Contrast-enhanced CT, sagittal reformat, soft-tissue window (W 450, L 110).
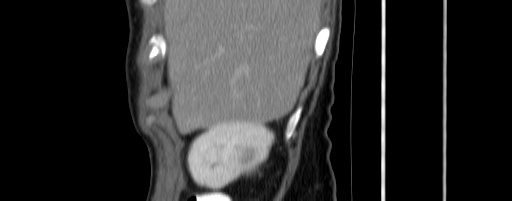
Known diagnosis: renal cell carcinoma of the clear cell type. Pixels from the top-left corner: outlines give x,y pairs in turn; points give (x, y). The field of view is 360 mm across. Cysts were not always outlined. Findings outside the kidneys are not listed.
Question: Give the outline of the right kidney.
Answer: Outline (226,120,246,120,266,124,273,130,274,140,266,159,261,163,258,156,252,153,241,161,241,170,249,174,243,174,223,187,200,187,192,180,186,161,189,145,195,135,212,124), 6.7 × 4.3 cm, about 200 HU.
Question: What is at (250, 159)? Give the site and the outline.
Answer: Outer part of the mass in the right kidney, 1.6 cm in long axis; outline (251,154,256,154,261,161,257,170,252,172,245,172,241,170,242,160).